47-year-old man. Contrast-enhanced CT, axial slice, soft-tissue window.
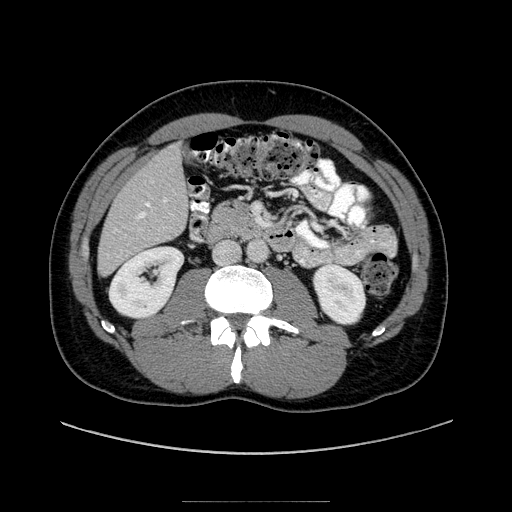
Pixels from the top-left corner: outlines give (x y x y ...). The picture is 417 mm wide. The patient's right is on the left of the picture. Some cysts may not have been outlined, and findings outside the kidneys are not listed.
- Right kidney: 72 mm in long axis; outline (161 246 180 250 183 262 167 301 157 313 144 318 132 318 120 314 112 307 109 287 123 263 142 251)
- Left kidney: 54 × 39 mm; outline (324 265 341 266 361 282 365 307 356 322 338 323 321 309 312 279 315 271)